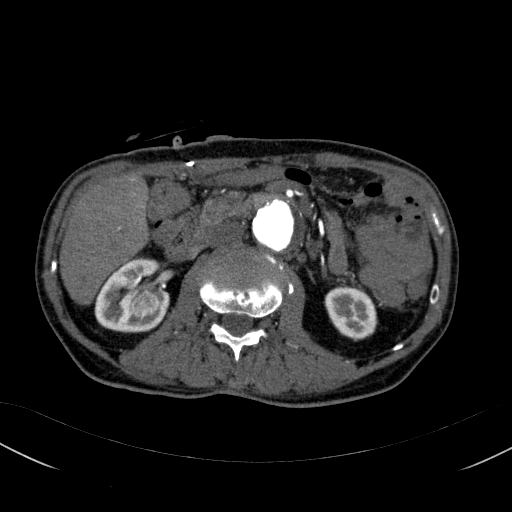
Picture 1: Contrast-enhanced CT (arterial phase), axial slice, soft-tissue window (W 450, L 110), mean of 3 thin slices.
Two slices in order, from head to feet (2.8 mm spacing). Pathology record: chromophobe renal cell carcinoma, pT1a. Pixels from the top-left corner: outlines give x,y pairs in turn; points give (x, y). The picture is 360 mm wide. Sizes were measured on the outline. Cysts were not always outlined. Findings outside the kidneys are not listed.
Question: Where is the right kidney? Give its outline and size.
Answer: Outline (133,259,155,260,164,290,169,295,169,304,161,321,151,329,140,332,115,331,100,325,95,316,95,303,108,277), 60 mm in long axis.
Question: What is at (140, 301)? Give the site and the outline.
Answer: Region outlined for the tumor in the right kidney; outline (142,289,147,289,158,292,161,298,161,301,156,313,149,316,141,317,132,314,130,310,129,305,132,296,135,292).
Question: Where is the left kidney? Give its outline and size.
Answer: Outline (338,287,354,288,367,293,374,306,377,317,374,331,364,338,357,339,341,334,328,316,324,302,325,294), 43 mm in long axis.
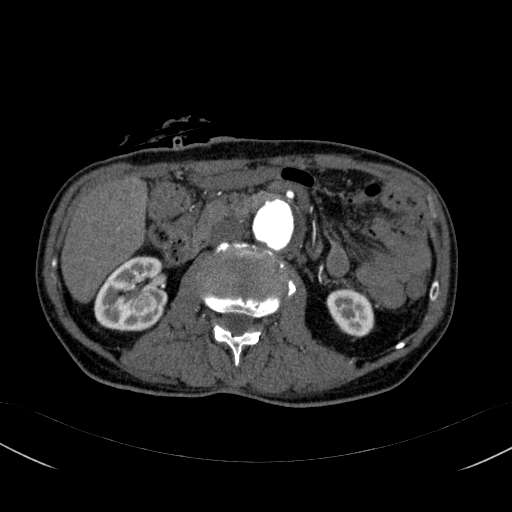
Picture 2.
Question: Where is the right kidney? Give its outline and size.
Answer: Outline (133,257,158,258,161,263,166,300,156,323,137,331,115,330,101,325,95,317,94,305,99,289,110,273), 61 × 46 mm.
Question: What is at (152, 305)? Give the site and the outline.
Answer: Region outlined for the tumor in the right kidney; outline (146,290,156,293,158,295,159,302,157,309,153,313,140,316,133,313,130,310,130,302,136,294,141,291).
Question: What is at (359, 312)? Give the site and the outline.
Answer: Left kidney, 40 × 30 mm; outline (347,289,365,295,370,303,373,315,371,331,362,336,343,332,327,307,327,295,333,291).